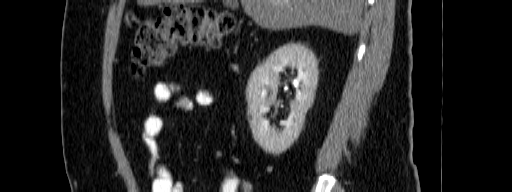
Contrast-enhanced CT, sagittal reformat, soft-tissue window (W 360, L 60).
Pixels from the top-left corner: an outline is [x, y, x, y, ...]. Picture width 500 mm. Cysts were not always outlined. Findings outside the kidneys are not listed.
[{"finding": "right kidney", "details": "115 × 68 mm", "outline": "[290, 41, 295, 43, 299, 41, 312, 49, 318, 59, 319, 72, 315, 95, 307, 111, 298, 137, 283, 152, 274, 155, 260, 147, 252, 135, 248, 121, 253, 116, 247, 114, 245, 90, 251, 72, 274, 49]"}]